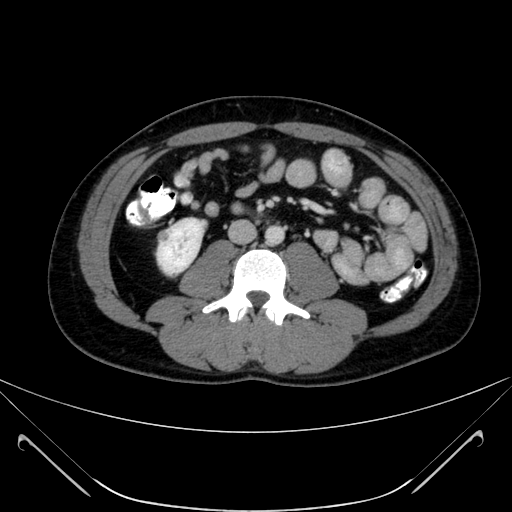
TECHNIQUE: Axial slice of a contrast-enhanced CT (venous phase), soft-tissue window (W 360, L 60).
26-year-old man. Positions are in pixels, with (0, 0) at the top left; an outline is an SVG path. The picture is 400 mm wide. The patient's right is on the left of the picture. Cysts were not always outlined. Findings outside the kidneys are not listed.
FINDINGS: Right kidney: 5.4 × 3.2 cm; outline M186 217L204 220L201 246L193 261L179 275L172 277L164 275L157 266L155 253L157 240L165 242L168 238L165 228Z.